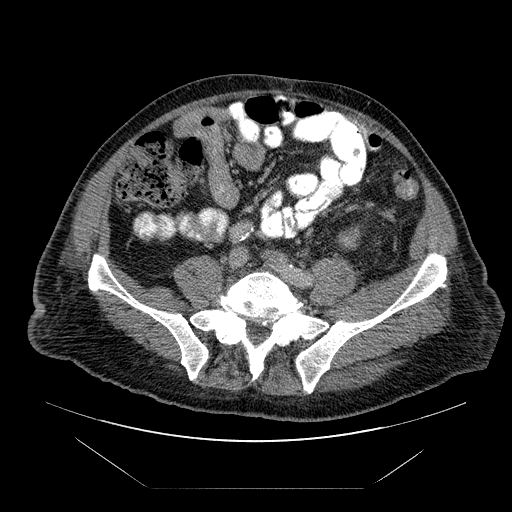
Contrast-enhanced CT, axial slice, soft-tissue window (W 360, L 60).
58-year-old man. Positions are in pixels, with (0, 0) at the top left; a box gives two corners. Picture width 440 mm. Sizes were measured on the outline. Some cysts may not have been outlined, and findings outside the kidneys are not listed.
The picture shows the outer part of the left renal cyst, 2.6 cm in long axis; box x1=336 y1=224 x2=361 y2=250.